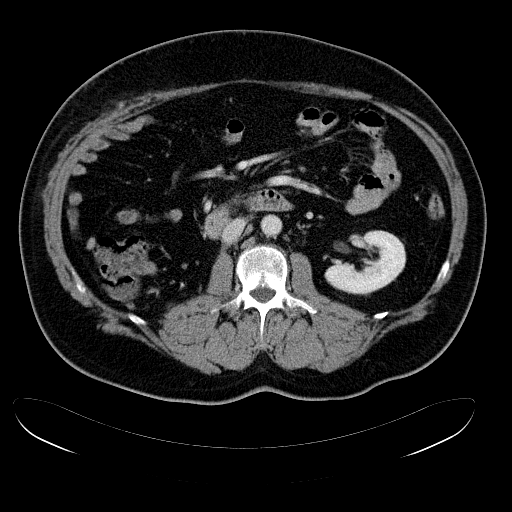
Picture 1: Venous-phase CT, axial slice, soft-tissue window.
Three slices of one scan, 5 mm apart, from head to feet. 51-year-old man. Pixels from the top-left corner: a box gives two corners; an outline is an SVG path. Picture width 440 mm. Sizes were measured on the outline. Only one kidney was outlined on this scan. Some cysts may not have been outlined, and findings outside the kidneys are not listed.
- Left kidney (part 1 of 2): box x1=340 y1=246 x2=349 y2=252
- Left kidney (part 2 of 2): 7.4 × 5.0 cm; outline M369 230H383L401 241L406 259L404 267L394 280L366 294L349 293L335 288L326 280L325 272L333 259L353 264L359 270L362 258L378 257L375 252L369 254L367 250L354 246L352 243L355 237Z
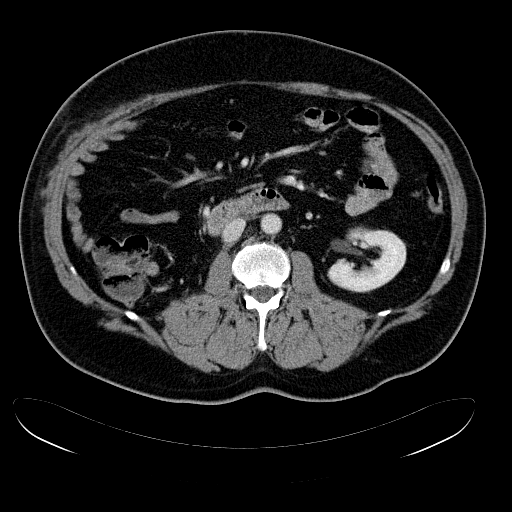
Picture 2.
- Left kidney: 7.3 × 5.6 cm; outline M357 227L388 230L401 238L406 248V257L401 270L387 283L369 291L347 290L334 284L327 275L329 268L340 258L352 262L354 269L358 270L364 264L369 265V260L378 257V247L361 248L352 244V247L361 251L360 254L339 250L347 239L348 231Z
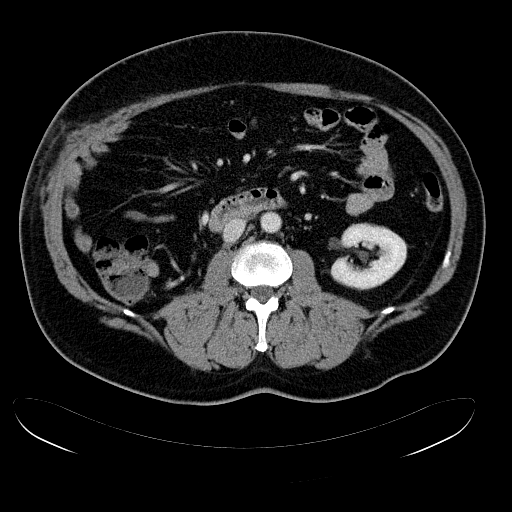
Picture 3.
- Left kidney: 7.0 × 5.7 cm; outline M355 223L383 226L401 237L407 246L401 268L383 283L366 289L341 284L331 273L334 261L348 255L354 264L361 267L377 257V245L372 250L359 244L356 250L367 254L365 261L353 250L340 247L343 232Z